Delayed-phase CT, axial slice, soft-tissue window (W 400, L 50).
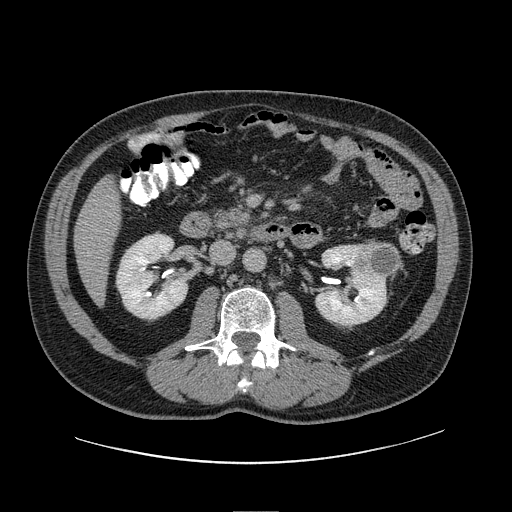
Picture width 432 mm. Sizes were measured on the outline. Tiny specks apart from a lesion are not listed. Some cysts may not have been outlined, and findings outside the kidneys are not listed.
FINDINGS:
1. Right kidney: 75 mm in long axis, averaging 145 HU.
2. Left kidney: 72 mm in long axis.
3. The picture shows a left renal mass, 43 × 30 mm, averaging 65 HU.
IMPRESSION: Tissue diagnosis of the left renal mass: renal cell carcinoma of the clear cell type.